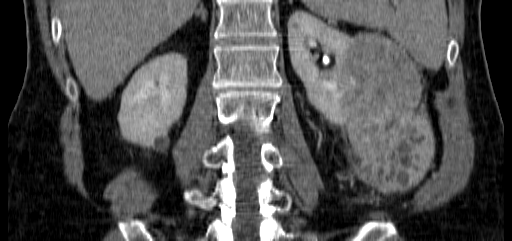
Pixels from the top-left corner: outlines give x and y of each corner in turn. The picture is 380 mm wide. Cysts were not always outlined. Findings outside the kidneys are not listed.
Right kidney: 7.7 cm in long axis, about 160 HU; <outline>178 53 184 55 187 68 186 95 178 118 165 135 155 137 152 147 125 139 121 135 117 117 122 91 141 65 160 55</outline>. The left kidney is seen (9.0 × 4.9 cm, averaging 145 HU); <outline>295 10 305 10 351 37 343 49 335 66 340 74 347 81 347 86 339 99 339 121 337 123 331 123 309 103 305 87 292 66 288 49 287 23 292 12</outline>. A left renal mass is seen (12.3 cm in long axis, averaging 90 HU); <outline>359 32 379 32 396 41 417 65 422 86 417 108 427 115 435 140 435 150 431 161 433 165 427 170 417 185 405 191 383 193 358 177 356 168 357 160 344 130 338 124 340 99 348 82 336 65 343 49 351 37</outline>.
Tissue diagnosis of the left renal mass: clear cell renal cell carcinoma.
Coronal reformat of a delayed-phase CT, soft-tissue window (W 450, L 110).